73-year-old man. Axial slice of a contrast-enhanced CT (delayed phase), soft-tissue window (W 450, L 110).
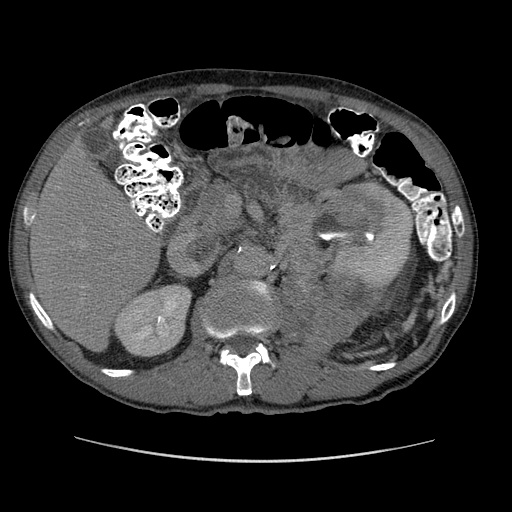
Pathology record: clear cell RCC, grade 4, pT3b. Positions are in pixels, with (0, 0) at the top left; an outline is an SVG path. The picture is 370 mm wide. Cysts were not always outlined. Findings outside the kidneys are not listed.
- Right kidney: 6.4 cm in long axis, mean 150 HU; outline M180 284L188 287L191 299L185 330L173 348L158 355L140 356L129 353L121 345L114 325L122 307L138 295L164 285Z
- Left kidney (part 1 of 2): outline M343 188L339 197L323 204V195L325 191Z
- Left kidney (part 2 of 2): mean 140 HU; outline M365 182L380 184L403 199L410 211L412 231L409 253L402 270L387 286L369 285L361 277L349 271L335 270L332 257L326 248L328 244L319 236V233L340 225L352 224L371 230L380 226L384 216L381 204L352 193L347 186Z
- Left renal mass: 11.0 cm in long axis, about 75 HU; outline M348 187L352 194H359L369 202L381 204L383 216L380 225L371 229L352 223L339 224L333 229L319 233V244L331 255L334 270L349 271L361 277L369 286L387 287V294L350 336L338 338L327 328H312L300 317L284 293L283 278L289 267L287 260L300 244L298 239L301 236L296 230L298 224L310 213L312 205H324L339 198L342 189Z